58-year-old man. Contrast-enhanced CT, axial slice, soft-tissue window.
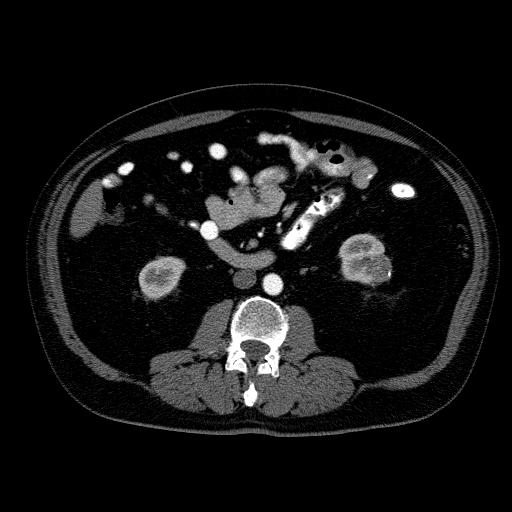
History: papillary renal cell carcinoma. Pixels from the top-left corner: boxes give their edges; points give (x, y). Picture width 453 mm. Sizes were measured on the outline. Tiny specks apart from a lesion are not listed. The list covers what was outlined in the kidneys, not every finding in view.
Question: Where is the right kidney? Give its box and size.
Answer: Box (left=138, top=257, right=185, bottom=299), 47 × 33 mm.
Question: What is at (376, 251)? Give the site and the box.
Answer: Left kidney (part 1 of 2), 49 × 46 mm; box (left=338, top=234, right=389, bottom=284).
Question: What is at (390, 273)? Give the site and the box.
Answer: Left kidney (part 2 of 2), 8 × 3 mm; box (left=388, top=270, right=391, bottom=278).
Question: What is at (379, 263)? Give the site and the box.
Answer: Region outlined for the tumor in the lower pole of the left kidney; box (left=372, top=259, right=391, bottom=280).